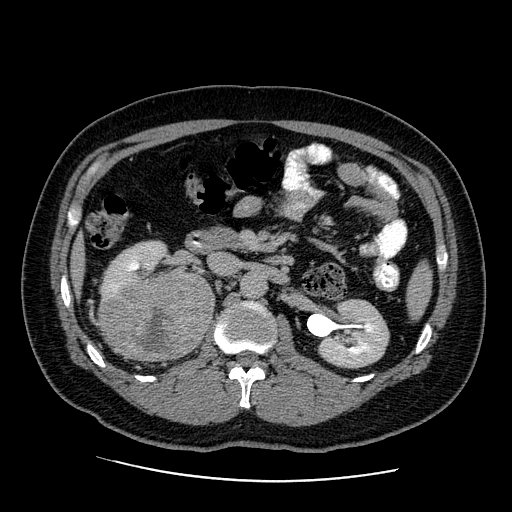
Picture 1: Delayed-phase CT, axial slice, soft-tissue window (W 360, L 60).
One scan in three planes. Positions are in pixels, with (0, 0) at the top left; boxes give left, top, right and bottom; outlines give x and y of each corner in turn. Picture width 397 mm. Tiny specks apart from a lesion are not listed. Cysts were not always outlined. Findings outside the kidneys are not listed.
[{"finding": "right kidney", "outline": "<outline>161 240 169 253 175 253 186 266 187 271 175 268 144 278 130 277 101 298 99 287 105 267 118 253 135 243</outline>"}, {"finding": "region outlined for the tumor in the right kidney", "outline": "<outline>174 269 194 273 207 281 215 299 212 318 199 345 188 354 174 360 143 362 124 358 104 341 97 324 97 312 101 299 112 293 120 282</outline>"}, {"finding": "left kidney", "details": "58 × 54 mm", "outline": "<outline>349 299 358 299 369 302 381 315 387 326 389 339 384 353 377 361 358 368 342 368 325 361 318 352 318 345 326 329 331 313 336 310 337 303</outline>"}]
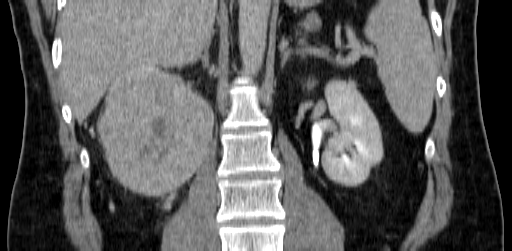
Picture 2: Delayed-phase CT, coronal reformat, soft-tissue window (W 360, L 60).
[{"finding": "right kidney", "outline": "<outline>141 64 154 64 161 69 157 72 154 70 136 70 132 73 125 72</outline>"}, {"finding": "region outlined for the tumor in the right kidney", "outline": "<outline>162 71 178 74 212 109 212 136 200 163 187 182 164 195 141 195 121 185 113 178 104 157 96 126 106 94 120 74</outline>"}, {"finding": "left kidney (part 1 of 2)", "details": "10 × 8 mm", "box": "<box>305 78 316 89</box>"}, {"finding": "left kidney (part 2 of 2)", "details": "85 × 49 mm, mean 125 HU", "outline": "<outline>349 80 356 84 375 116 381 133 382 157 379 163 371 168 364 182 357 186 342 186 334 182 327 175 321 162 321 154 331 130 331 117 325 105 324 90 328 81</outline>"}]
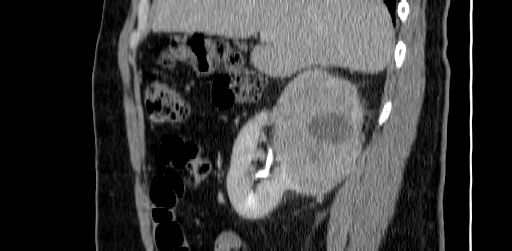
Picture 3: Delayed-phase CT, sagittal reformat, soft-tissue window (W 360, L 60).
[{"finding": "right kidney (part 1 of 2)", "outline": "<outline>281 94 280 101 271 114 271 144 282 173 294 191 286 193 273 211 264 217 243 218 233 208 225 186 234 139 248 119 261 109 271 108</outline>"}, {"finding": "right kidney (part 2 of 2)", "outline": "<outline>308 68 320 68 310 73 296 76 300 71</outline>"}, {"finding": "region outlined for the tumor in the right kidney", "outline": "<outline>313 71 327 71 351 81 357 87 365 111 360 136 362 147 352 169 339 185 323 195 302 195 295 192 285 177 272 144 272 114 289 81</outline>"}]
Pathology of the tumor in the right kidney: renal cell carcinoma of the clear cell type.